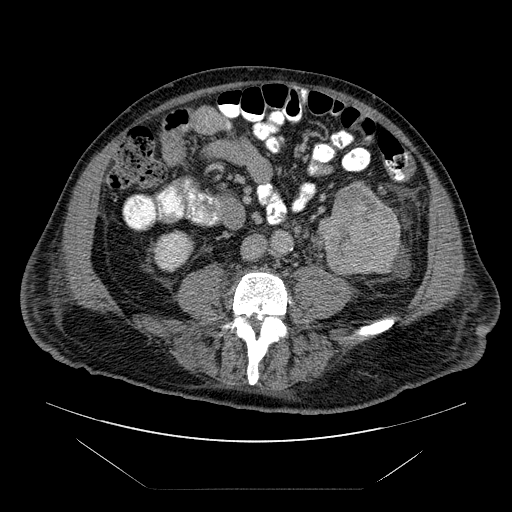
Picture 1: Axial slice of a contrast-enhanced CT, soft-tissue window (W 360, L 60).
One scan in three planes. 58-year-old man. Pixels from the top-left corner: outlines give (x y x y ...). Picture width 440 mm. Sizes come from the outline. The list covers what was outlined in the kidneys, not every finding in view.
Right kidney: 3.8 × 3.1 cm; outline (175 230 180 230 186 233 193 244 193 248 187 261 175 270 168 271 162 270 155 264 153 250 157 239 162 234). A cyst in the left kidney is seen (9.6 × 7.3 cm); outline (355 181 365 182 382 202 393 209 400 225 401 244 409 254 411 269 408 277 395 277 390 272 354 273 345 276 329 268 325 250 322 246 318 246 314 242 319 221 325 216 330 215 335 194 340 189).
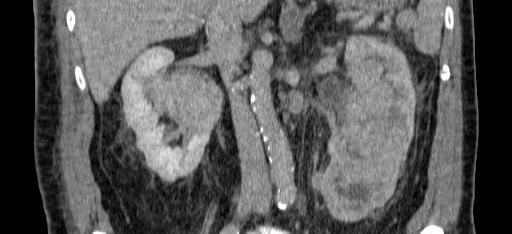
Picture 2: Coronal reformat of a contrast-enhanced CT, soft-tissue window.
The right kidney is seen; outline (155 45 163 45 174 51 175 61 188 59 192 67 182 67 170 74 156 74 148 81 146 85 149 97 156 109 164 114 161 117 161 121 168 124 171 121 174 122 181 128 186 129 189 134 210 133 202 158 195 170 171 182 164 181 147 167 144 155 135 144 135 134 127 126 124 119 120 96 121 82 129 66 142 51). Right renal mass: 7.0 × 5.2 cm; outline (183 68 202 70 222 91 221 116 209 133 189 133 156 109 149 97 148 81 156 75 170 75). Left kidney (part 1 of 2): 4.2 × 1.3 cm; outline (334 110 337 112 342 146 331 158 328 153 327 142 331 134 329 120). Left kidney (part 2 of 2): outline (352 35 373 35 393 42 401 49 408 61 414 87 414 112 391 82 381 78 380 71 370 72 365 69 352 75 350 81 346 76 344 61 347 37). A cyst or adjoining cysts in the left kidney is seen (13.3 cm in long axis); outline (365 70 369 73 379 72 381 78 391 82 395 91 406 100 413 112 413 134 405 166 393 196 383 207 378 208 358 221 347 223 332 216 326 207 323 196 312 186 311 179 316 171 324 170 332 156 343 147 340 119 333 104 335 89 350 83 352 75).
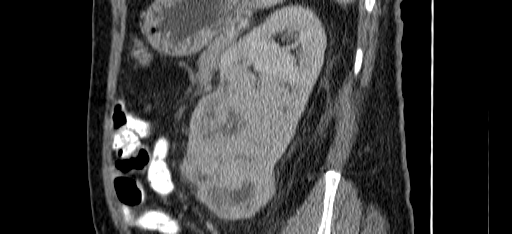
Picture 3: Sagittal reformat of a contrast-enhanced CT, soft-tissue window.
Cyst or adjoining cysts in the left kidney: 12.9 × 8.4 cm; outline (248 72 258 80 276 80 286 89 293 105 294 133 274 168 276 188 270 200 251 217 223 219 197 200 196 189 184 179 180 165 190 140 208 135 222 125 216 119 215 106 223 82 230 75). The left kidney is seen; outline (297 3 310 7 324 26 326 43 323 64 295 128 292 96 276 79 259 79 243 71 227 77 216 98 215 119 222 126 208 135 189 140 190 119 198 101 215 90 220 84 219 64 222 53 263 22 271 12).
Over the whole scan the cyst in the left kidney measures 10.9 × 7.0 × 13.9 cm (long axis, short axis, height), about 450 mL.